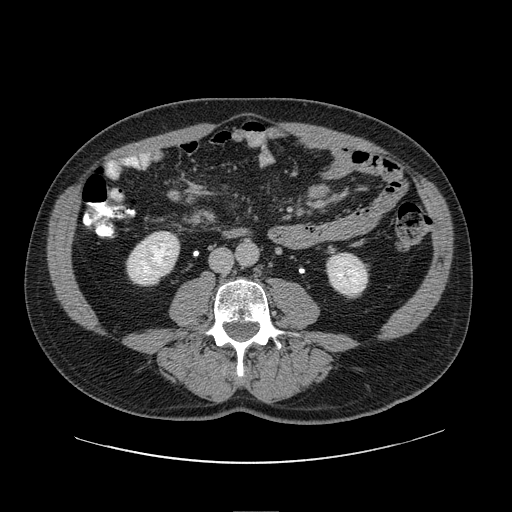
Picture 1: Contrast-enhanced CT (delayed phase), axial slice, soft-tissue window (W 400, L 50).
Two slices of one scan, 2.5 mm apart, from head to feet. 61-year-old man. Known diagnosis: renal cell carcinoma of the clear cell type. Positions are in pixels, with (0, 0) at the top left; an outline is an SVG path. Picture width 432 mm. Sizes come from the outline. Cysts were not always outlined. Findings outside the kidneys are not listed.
- Right kidney: 5.5 × 3.6 cm; outline M156 231H168L176 235L179 241V252L171 271L152 285L132 283L126 271V261L134 246Z
- Left kidney: 4.3 cm in long axis; outline M336 252L352 253L366 265L368 273L367 284L361 295L355 298H348L335 291L329 283L325 270V264L328 257Z
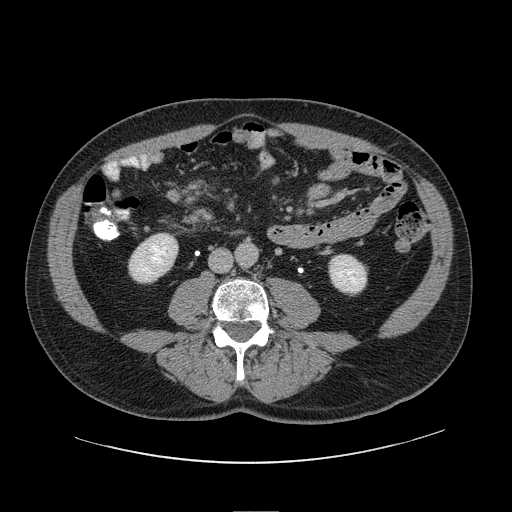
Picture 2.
- Right kidney: 5.1 × 3.4 cm; outline M156 233H168L173 236L178 244V251L171 269L152 283H138L132 280L128 271V260L136 246L148 236Z
- Left kidney: 4.0 cm in long axis; outline M341 253L350 254L363 263L367 271V281L362 291L351 296L332 286L328 274V263L333 255Z